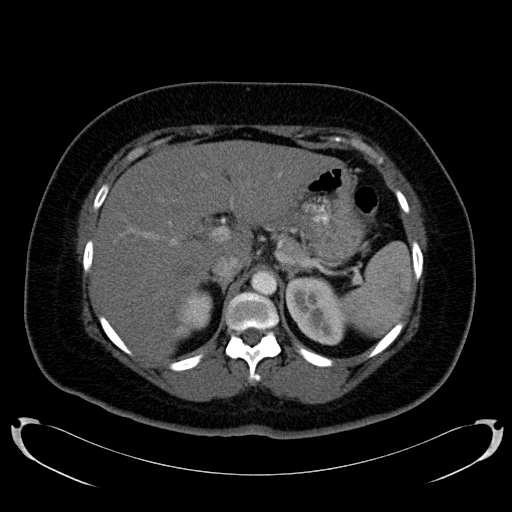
Picture 1: Contrast-enhanced CT, axial slice, soft-tissue window.
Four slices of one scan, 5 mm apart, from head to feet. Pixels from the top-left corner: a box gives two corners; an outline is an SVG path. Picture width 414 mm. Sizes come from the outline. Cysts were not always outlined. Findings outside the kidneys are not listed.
Right kidney: 46 × 27 mm; outline M204 290L208 291L211 295L212 307L211 317L208 326L193 332L185 339H179L175 334V329L179 324L178 316L182 304L187 296L195 291Z. Left kidney: 65 mm in long axis; outline M301 276L322 277L334 288L339 296L340 309L346 323L343 338L337 344H322L310 339L301 331L288 312L286 289L290 280Z.
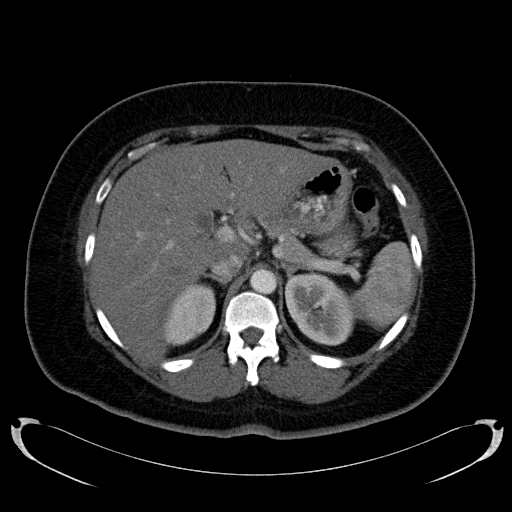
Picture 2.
The right kidney is seen (57 × 36 mm); outline M202 284L209 286L213 290L215 310L210 326L197 338L184 344L173 345L167 343L163 324L173 299L189 285Z. The picture shows the left kidney, 69 × 48 mm; outline M307 273L321 274L342 288L353 319L351 334L337 345H327L301 333L288 313L285 299V286L290 277Z. The edge of the left renal mass is seen (7 × 6 mm); box x1=352 y1=306 x2=358 y2=314.
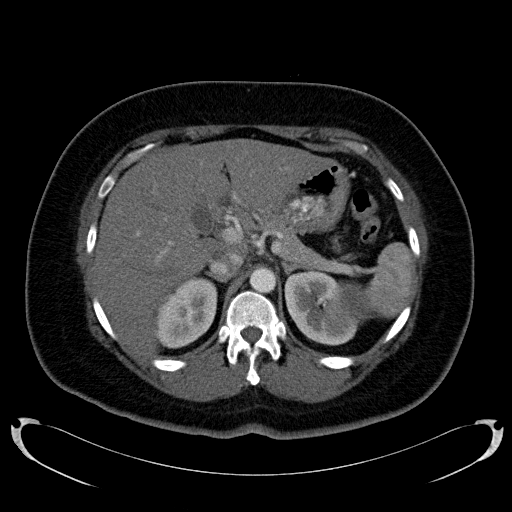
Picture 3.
The picture shows the right kidney, 66 mm in long axis; outline M201 277L210 280L216 288L217 299L215 314L209 328L198 339L184 346L169 348L162 346L156 335V316L160 303L175 288L188 279Z. The left kidney is seen; outline M315 271L334 277L337 285L335 293L327 303L326 313L338 326H357L352 339L337 345H328L306 338L288 313L284 289L288 276Z. A left renal mass is seen (40 mm in long axis); outline M338 281H353L364 286L375 313L358 325L337 326L327 313V304L336 293Z.
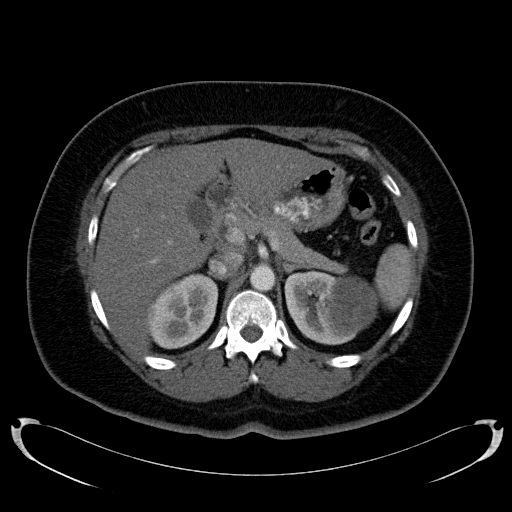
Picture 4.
The right kidney is seen (70 mm in long axis); outline M200 274L211 277L218 290L211 326L198 339L185 346L168 349L156 344L148 327V309L164 288L184 276Z. The picture shows the left kidney, outline M306 271H318L336 276L324 298L322 315L328 326L336 334H356L355 337L343 343L325 344L303 336L288 313L284 288L288 276Z. A left renal mass is seen (50 × 44 mm); outline M350 275L364 279L375 289L378 300L377 315L369 326L358 332L343 335L336 334L328 325L323 309L327 293L338 276Z.
Pathology of the left renal mass: papillary RCC.